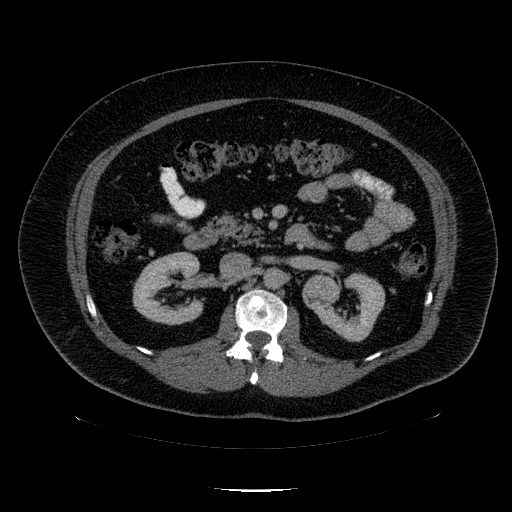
Picture 1: Contrast-enhanced CT, axial slice, soft-tissue window (W 450, L 110).
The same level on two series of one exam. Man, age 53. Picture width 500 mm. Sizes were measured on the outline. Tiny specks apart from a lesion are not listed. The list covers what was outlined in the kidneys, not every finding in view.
FINDINGS:
1. The right kidney is seen (7.9 cm in long axis, about 130 HU).
2. The picture shows a left renal mass, 3.8 × 3.6 cm, averaging 110 HU.
3. The picture shows the left kidney (part 1 of 2).
4. The left kidney (part 2 of 2) is seen (about 130 HU).
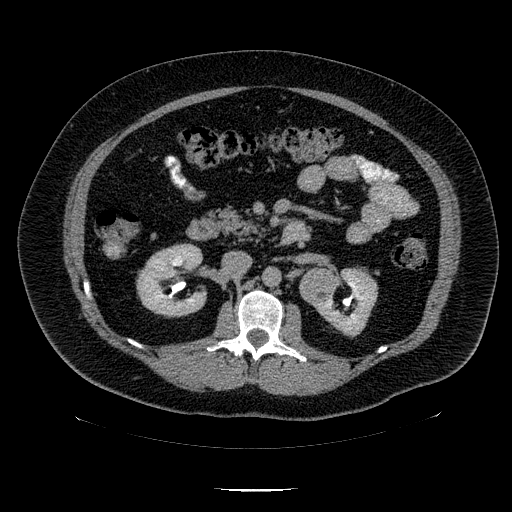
Picture 2: Axial slice of a contrast-enhanced CT, soft-tissue window (W 360, L 60).
FINDINGS:
1. The picture shows the right kidney, 7.9 × 7.1 cm, about 115 HU.
2. Left renal mass: 4.1 × 3.6 cm, about 75 HU.
3. The picture shows the left kidney, mean 115 HU.
The left renal mass measures 110 HU on picture 1 and 75 HU on picture 2.
IMPRESSION: Tissue diagnosis of the left renal mass: renal cell carcinoma of the clear cell type.